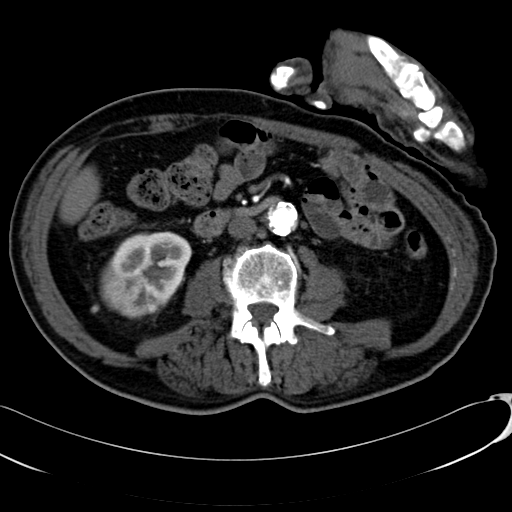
TECHNIQUE: Arterial-phase CT, axial slice, soft-tissue window (W 450, L 110).
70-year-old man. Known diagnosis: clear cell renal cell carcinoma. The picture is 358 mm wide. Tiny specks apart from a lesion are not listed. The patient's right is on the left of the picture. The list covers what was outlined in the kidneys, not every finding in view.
FINDINGS:
1. Edge of the tumor in the right kidney: 38 × 30 mm.
2. The picture shows the right kidney.